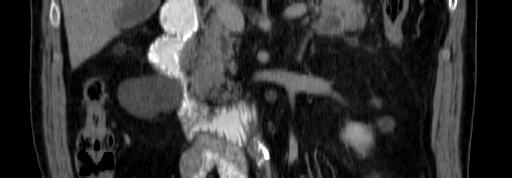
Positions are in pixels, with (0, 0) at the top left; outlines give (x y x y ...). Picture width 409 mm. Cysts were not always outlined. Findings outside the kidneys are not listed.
- Right renal cyst: 5.1 × 3.5 cm, about 15 HU; outline (165 75 176 78 181 95 178 105 168 111 159 111 150 118 142 118 132 114 119 102 119 87 122 82 130 78)
- Left kidney: 2.9 cm in long axis, about 120 HU; outline (349 122 359 122 362 125 369 125 373 142 363 155 343 139 342 132)
- Cyst in the left kidney: 1.3 cm in long axis, mean 10 HU; outline (384 116 390 116 393 123 390 130 382 130 379 127 379 119)
Contrast-enhanced CT, coronal reformat, soft-tissue window (W 450, L 110).